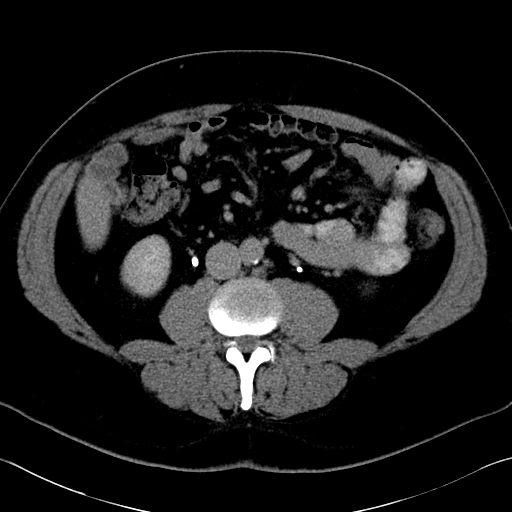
Axial slice of a delayed-phase CT, soft-tissue window (W 300, L 70).
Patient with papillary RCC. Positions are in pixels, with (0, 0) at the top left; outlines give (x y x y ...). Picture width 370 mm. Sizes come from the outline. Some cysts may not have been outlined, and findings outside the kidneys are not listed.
- Right kidney: 47 × 35 mm; outline (158 235 169 246 169 273 156 295 143 297 132 294 122 283 120 267 136 242)